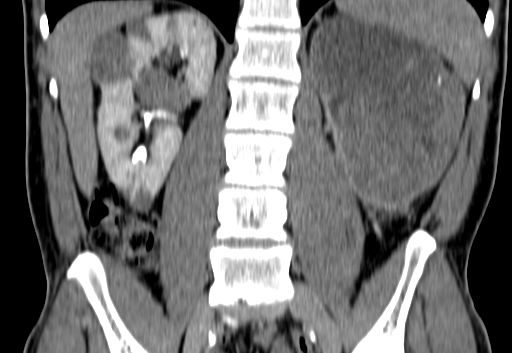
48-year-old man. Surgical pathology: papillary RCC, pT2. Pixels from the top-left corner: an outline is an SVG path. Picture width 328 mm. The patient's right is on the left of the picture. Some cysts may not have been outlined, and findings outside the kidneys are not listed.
FINDINGS:
1. The right kidney (part 1 of 2) is seen (81 × 57 mm); outline M132 80L139 104L153 110H180L178 121L182 140L155 197L149 189L141 186L130 201L118 192L106 172L97 136V111L101 102L99 85Z.
2. The picture shows the right kidney (part 2 of 2), outline M190 7L205 15L217 31L214 35L213 74L207 93L201 98L191 100L183 109L190 94L176 77L183 61L168 66L166 70L151 65L142 67L128 36L149 40L151 33L145 17Z.
3. A left renal mass is seen (135 × 90 mm, averaging 40 HU); outline M339 14L388 24L417 38L438 53L464 90L463 124L450 163L438 183L413 201L404 214L380 210L359 198L336 156L334 137L329 127L330 112L312 78L310 49L318 26Z.
Contrast-enhanced CT (delayed phase), coronal reformat, soft-tissue window (W 300, L 70).